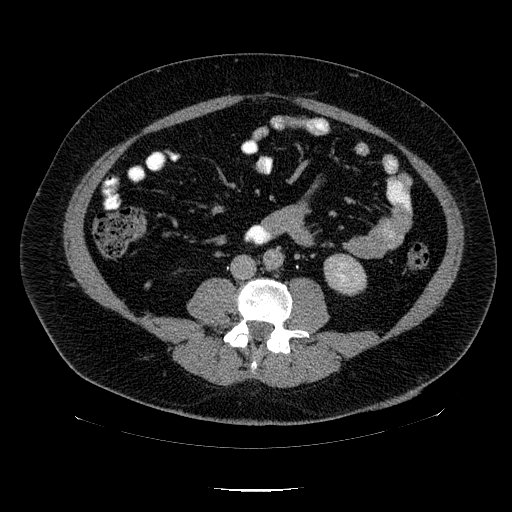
Picture 1: Contrast-enhanced CT, axial slice, soft-tissue window.
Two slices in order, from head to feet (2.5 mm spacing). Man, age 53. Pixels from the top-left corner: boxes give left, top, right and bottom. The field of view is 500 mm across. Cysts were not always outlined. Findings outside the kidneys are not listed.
- Left kidney: 4.8 × 3.7 cm; <box>323 254 366 296</box>
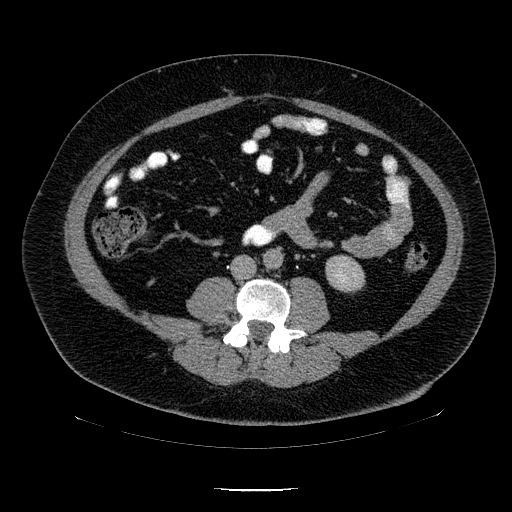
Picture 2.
- Left kidney: 4.5 × 3.5 cm; <box>325 254 365 292</box>